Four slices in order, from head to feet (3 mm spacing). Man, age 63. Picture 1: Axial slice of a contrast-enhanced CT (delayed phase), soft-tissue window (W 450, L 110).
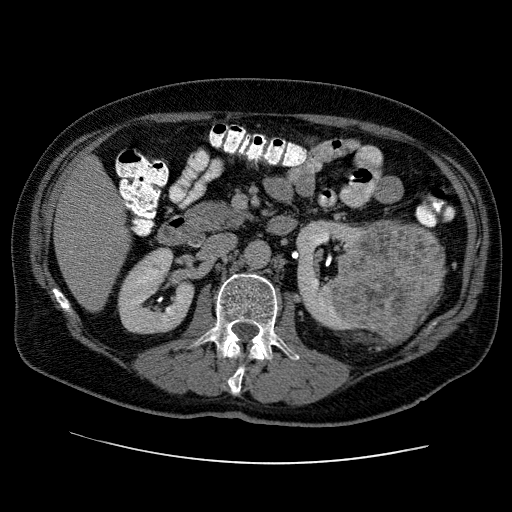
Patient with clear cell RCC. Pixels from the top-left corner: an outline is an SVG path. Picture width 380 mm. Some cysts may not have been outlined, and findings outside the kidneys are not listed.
- Right kidney: 6.8 × 5.3 cm, mean 150 HU; outline M161 248L168 249L172 254L171 271L184 273L193 286L189 307L182 321L169 330L153 333L132 332L124 328L118 311L121 285L132 268L143 257Z
- Left kidney (part 1 of 2): about 150 HU; outline M332 220L359 227L345 251L335 260L339 253L333 248L338 242L329 241L326 245L319 246L323 252L318 263L319 279L322 281L327 276L331 278L327 286L329 304L335 315L350 327L349 329H333L315 321L306 310L299 293L296 239L300 228L311 221Z
- Left kidney (part 2 of 2): 1.1 × 0.6 cm; outline M327 253H329L331 255L332 260L329 266L326 267L324 266V261Z
- Mass in the left kidney: 9.6 × 7.9 cm, about 90 HU; outline M381 219H397L403 223H415L434 232L444 248L446 272L442 292L420 314L417 324L407 338L393 345L384 343L375 332L364 328H351L341 321L333 311L328 295V285L338 273L336 259L345 252L360 227Z
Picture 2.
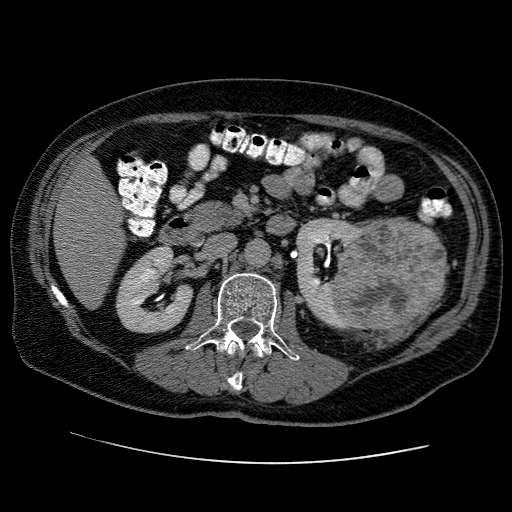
- Right kidney: 6.8 × 5.4 cm, averaging 155 HU; outline M158 247H168L173 254L171 270L174 273H180L181 277L176 279L173 278L170 283H163L158 292L148 297L141 306L156 309L157 303L154 300L164 292L165 304L170 303V297L180 284H185L192 290L187 309L180 321L166 330L139 332L130 330L122 324L116 309V297L120 283L127 271L143 255Z
- Left kidney: mean 160 HU; outline M312 219H337L357 226L338 257L331 251L328 268L323 267V258L315 253L313 255L321 279L326 276L330 279V306L347 327L345 328L330 326L317 319L299 290L295 259L296 236L300 226Z
- Mass in the left kidney: 9.7 cm in long axis, mean 90 HU; outline M401 216L437 232L445 249L449 269L445 277V290L439 302L428 313L418 318L402 339L390 342L386 340L384 332L347 327L332 309L329 285L338 271V257L358 227L369 220Z
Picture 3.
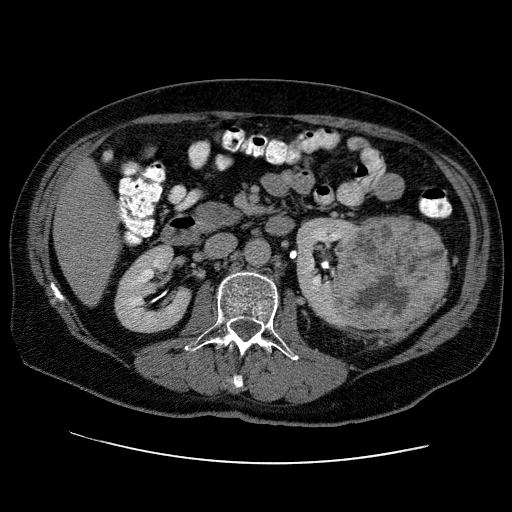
- Right kidney: 6.9 × 5.4 cm, about 150 HU; outline M158 246H169L173 251L175 264L171 276L145 300L148 302L165 290L169 292L183 286L190 292L185 311L167 328L151 332L131 330L120 323L115 311L114 301L119 281L141 254Z
- Left kidney: about 155 HU; outline M318 217L344 219L356 225L342 243L337 255L334 256L331 250L329 251L332 259L330 265L334 268L328 288L330 306L343 324L342 326L330 324L317 316L299 286L295 261L297 231L302 223Z
- Mass in the left kidney: 9.9 × 8.5 cm, mean 90 HU; outline M405 215L421 221L439 232L447 251L449 282L440 304L423 322L410 326L398 337L387 329L345 326L331 306L329 288L338 264L336 256L357 225L371 217Z
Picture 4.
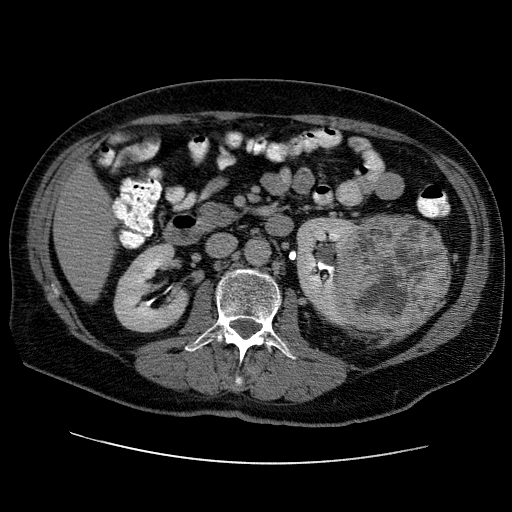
- Right kidney: 7.0 × 5.3 cm, about 160 HU; outline M157 245H171L174 249L175 267L168 270H157L151 281L157 284L166 280V283L142 298L156 297L151 305L157 307L167 296L163 293L170 285L178 283L188 296L184 310L171 324L157 330L139 331L123 326L117 318L113 304L119 278L142 252Z
- Left kidney: outline M338 217L356 224L342 239L333 257L329 293L341 325L328 321L315 310L299 283L295 262L296 237L301 223L311 218Z
- Mass in the left kidney: 10.1 cm in long axis, about 85 HU; outline M376 214L411 215L434 225L440 232L449 255L451 277L441 306L423 323L403 333L389 329L362 330L351 325H343L332 304L330 289L334 272L333 263L339 245L357 224L366 217Z